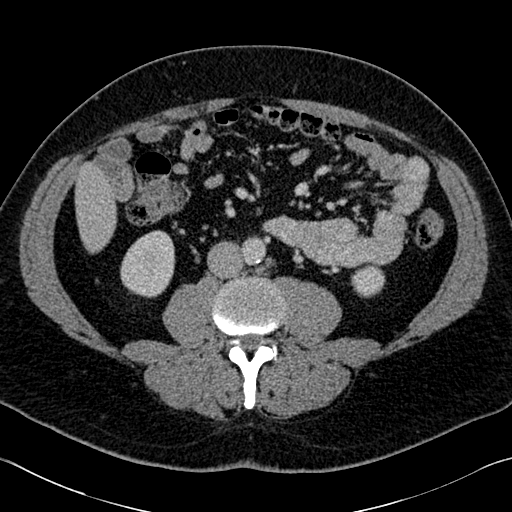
Picture 1: Axial slice of a contrast-enhanced CT, soft-tissue window (W 350, L 50).
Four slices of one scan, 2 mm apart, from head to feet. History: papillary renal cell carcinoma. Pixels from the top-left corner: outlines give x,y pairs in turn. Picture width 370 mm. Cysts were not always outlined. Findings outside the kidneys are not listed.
The picture shows the right kidney, 50 × 38 mm; outline (159,230,166,232,171,240,173,270,165,290,156,296,147,297,131,292,122,284,120,268,123,258,137,239). Left kidney: 25 × 22 mm; outline (367,266,373,266,380,269,383,272,385,279,383,287,380,292,373,296,368,297,362,297,359,296,353,289,351,284,351,275,355,271).
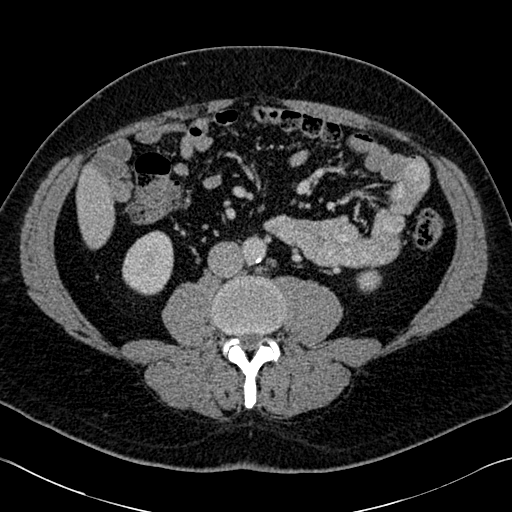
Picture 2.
The picture shows the right kidney, 47 mm in long axis; outline (158,231,164,233,170,241,172,267,162,290,154,294,143,294,126,282,122,276,122,267,128,250,137,239,150,232). The left kidney is seen (19 mm in long axis); outline (368,270,375,270,381,277,380,283,373,291,364,291,360,289,356,279,361,272).
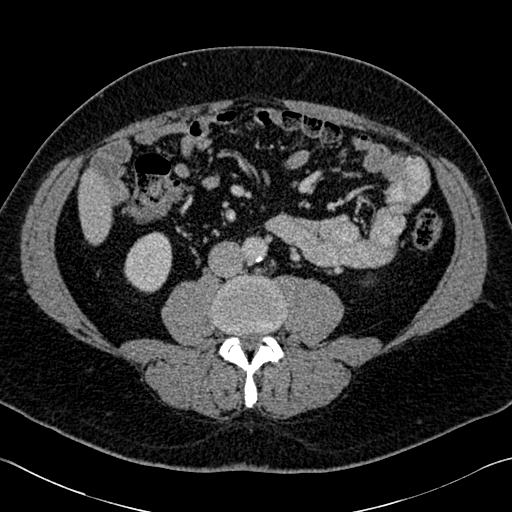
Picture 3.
Right kidney: 45 × 32 mm; outline (158,232,169,243,170,267,165,280,158,289,150,292,142,291,128,279,125,271,126,260,131,247,140,238).
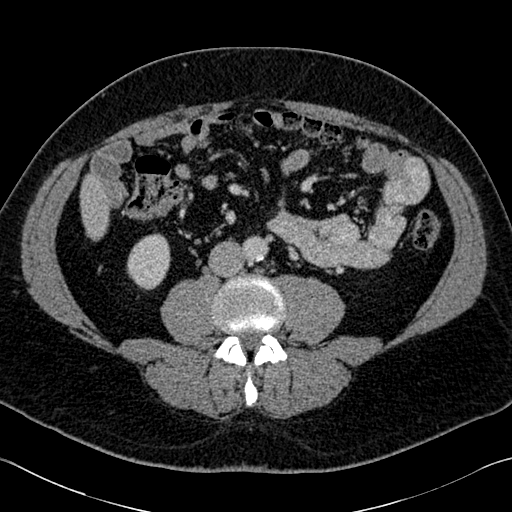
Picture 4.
Right kidney: 42 × 30 mm; outline (157,233,168,244,169,265,161,283,147,290,129,276,127,264,133,246,143,238).